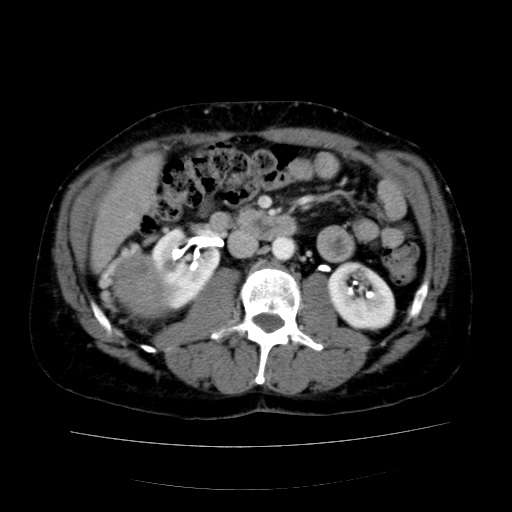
Picture 1: Contrast-enhanced CT, axial slice, soft-tissue window.
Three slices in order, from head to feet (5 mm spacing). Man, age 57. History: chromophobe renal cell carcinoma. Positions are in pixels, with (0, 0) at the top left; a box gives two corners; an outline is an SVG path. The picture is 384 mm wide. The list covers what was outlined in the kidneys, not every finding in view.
The picture shows the outer part of the right renal mass (part 1 of 2), 58 mm in long axis; outline M128 250H139L150 254L170 285L172 293L168 302L172 310L165 317L145 322L134 318L117 302L113 293L112 270L116 260Z. The outer part of the right renal mass (part 2 of 2) is seen (9 × 9 mm); box x1=164 y1=259 x2=175 y2=270. The picture shows the right kidney, outline M176 228L195 236L204 244L217 248L220 255L217 267L201 291L178 309L171 307L169 301L172 289L150 253L160 236Z. The picture shows the left kidney, 58 × 43 mm; outline M351 261L358 262L384 280L393 294L395 307L394 315L387 325L377 329H362L351 326L341 318L331 300L328 286L330 275L339 265Z.
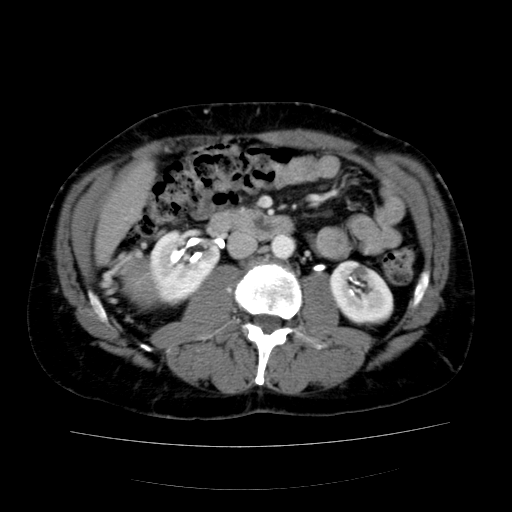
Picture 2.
The picture shows the outer part of the right renal mass, 46 × 27 mm; outline M130 254L144 256L149 260L163 302L154 309L139 310L120 291V267Z. Right kidney: 58 mm in long axis; outline M173 230L187 231L204 244L216 246L219 250V258L199 287L187 300L170 305L164 303L152 272L149 255L156 240Z. Left kidney: 56 mm in long axis; outline M349 260L356 261L372 269L384 279L393 299V309L388 320L379 324H358L341 313L330 285L331 274L338 264Z.
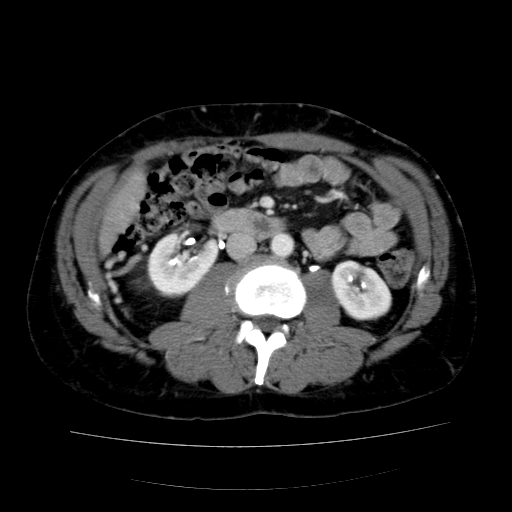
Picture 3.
Outer part of the right renal mass: 17 × 13 mm; outline M146 275L148 277L152 287L149 289L139 291L134 288L133 284L131 282L138 277Z. The right kidney is seen (58 × 45 mm); outline M188 228L195 230L192 235L198 240L203 237L211 239L218 251L216 260L195 287L185 294L174 297L163 296L154 290L147 275V262L150 252L159 238L176 229Z. The picture shows the left kidney, 53 × 38 mm; outline M352 260L373 269L380 275L391 295V305L385 315L375 319L359 320L346 314L332 284V273L337 263Z.